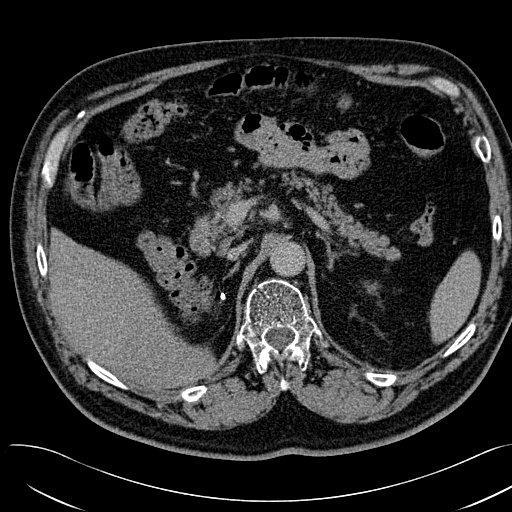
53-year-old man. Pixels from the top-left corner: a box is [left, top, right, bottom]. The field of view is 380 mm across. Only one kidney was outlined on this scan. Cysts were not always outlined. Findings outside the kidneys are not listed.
Left kidney: 13 mm in long axis, averaging 20 HU; box [364, 281, 377, 294].
Axial slice of a contrast-enhanced CT (delayed phase), soft-tissue window (W 350, L 50).